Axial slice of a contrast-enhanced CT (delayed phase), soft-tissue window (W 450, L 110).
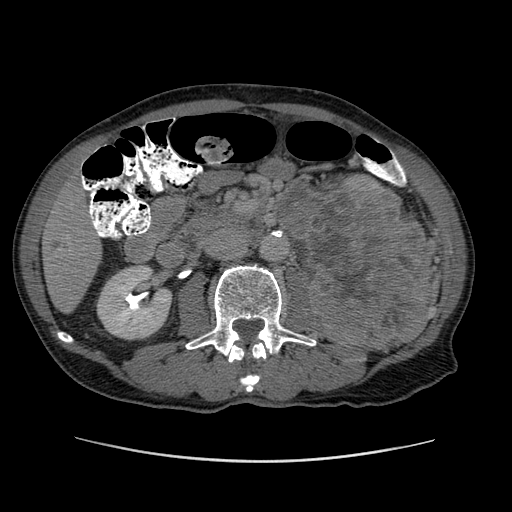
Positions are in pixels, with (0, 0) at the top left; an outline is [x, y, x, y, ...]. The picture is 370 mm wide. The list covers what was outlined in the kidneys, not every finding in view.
FINDINGS:
1. Right kidney: 5.6 × 5.2 cm, about 170 HU; outline [131, 266, 146, 266, 163, 279, 163, 285, 171, 294, 167, 317, 158, 331, 142, 339, 131, 340, 117, 337, 106, 330, 98, 317, 97, 304, 105, 282, 120, 270].
2. A left renal mass is seen (14.6 × 10.2 cm, about 70 HU); outline [362, 173, 374, 177, 401, 196, 404, 211, 421, 223, 428, 240, 434, 249, 431, 266, 437, 294, 430, 319, 414, 339, 386, 351, 367, 351, 358, 346, 335, 343, 327, 338, 319, 318, 310, 310, 306, 293, 309, 273, 301, 264, 297, 244, 279, 225, 274, 213, 275, 195, 295, 178, 302, 178, 317, 186, 326, 181, 341, 181, 350, 174].
IMPRESSION: The left renal mass proved to be clear cell renal cell carcinoma.